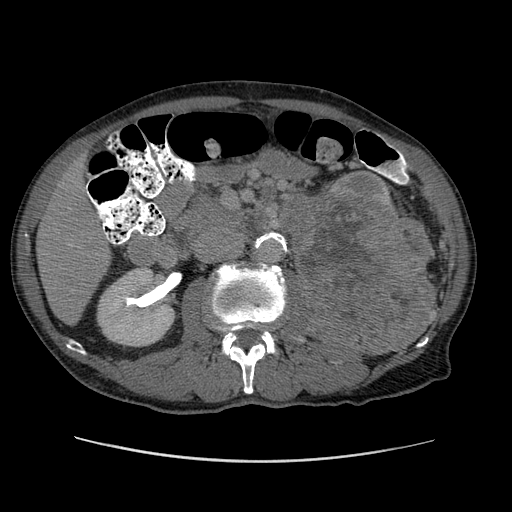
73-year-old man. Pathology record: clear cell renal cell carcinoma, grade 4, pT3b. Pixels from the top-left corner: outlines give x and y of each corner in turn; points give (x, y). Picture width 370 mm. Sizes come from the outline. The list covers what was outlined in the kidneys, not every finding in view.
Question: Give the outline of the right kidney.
Answer: <outline>135 268 146 268 153 272 158 288 172 307 173 321 164 335 152 344 134 347 115 343 105 337 98 324 99 299 107 286 123 274</outline>, 59 × 56 mm.
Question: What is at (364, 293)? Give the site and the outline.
Answer: Tumor in the left kidney, 144 × 108 mm; <outline>362 170 371 172 385 182 399 215 411 217 423 223 434 250 427 267 428 278 435 285 436 303 431 322 405 349 371 356 334 343 325 343 317 337 312 322 312 312 306 304 302 281 296 270 291 239 282 229 279 218 280 196 292 187 300 186 312 194 328 187 344 174</outline>.
Delayed-phase CT, axial slice, soft-tissue window (W 450, L 110).